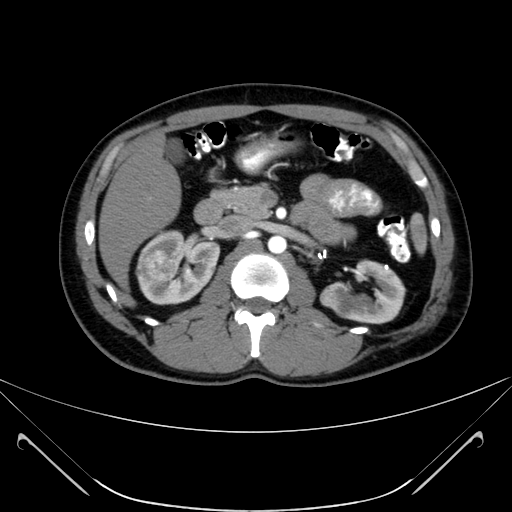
Picture 1: Axial slice of an arterial-phase CT, soft-tissue window (W 350, L 50), mean of 3 thin slices.
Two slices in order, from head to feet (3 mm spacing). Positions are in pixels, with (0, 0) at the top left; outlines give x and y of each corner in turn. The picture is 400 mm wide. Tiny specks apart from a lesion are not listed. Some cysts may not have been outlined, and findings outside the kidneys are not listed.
FINDINGS:
1. Right renal mass: 3.3 × 2.4 cm, about 100 HU; <outline>158 249 167 252 175 260 177 266 175 274 168 278 156 281 136 273 136 270 140 268 143 256</outline>.
2. The right kidney is seen; <outline>177 230 184 239 216 242 220 250 214 271 196 295 179 303 157 304 144 296 135 272 157 282 174 275 178 267 172 256 158 248 146 253 140 268 136 270 141 249 158 233</outline>.
3. Cyst in the lower pole of the left kidney: 1.6 × 1.2 cm, mean 20 HU; <outline>349 298 353 301 353 307 349 314 341 316 338 314 338 305 341 300</outline>.
4. Left kidney: <outline>362 260 387 265 404 288 402 303 396 317 382 323 363 323 342 317 352 310 353 300 348 297 340 300 337 314 322 303 321 293 327 285 341 281 349 283 352 295 363 293 374 299 373 288 378 287 370 275 367 280 357 281 352 272</outline>.
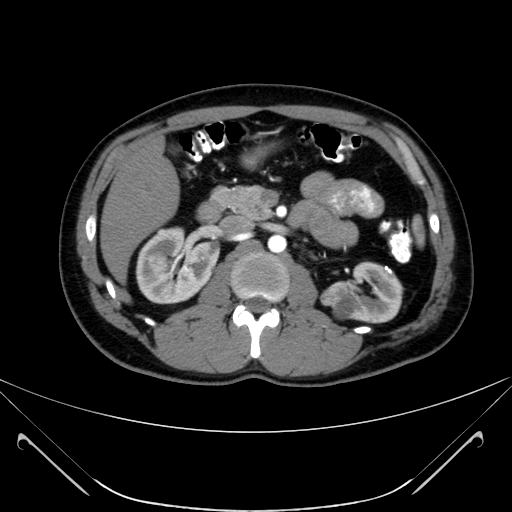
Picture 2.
FINDINGS:
1. The outer part of the right renal mass is seen (2.0 × 1.9 cm); <outline>158 253 166 255 171 264 168 273 157 277 152 275 146 261 151 255</outline>.
2. The right kidney is seen (7.0 × 6.0 cm); <outline>181 228 185 236 197 238 197 243 209 241 209 253 219 250 211 275 204 286 188 299 174 303 158 303 147 299 138 287 135 274 138 253 159 229</outline>.
3. A right renal cyst is seen (1.2 cm in long axis); <outline>217 240 219 242 219 249 210 253 210 242</outline>.
4. Cyst in the lower pole of the left kidney: 2.1 × 1.6 cm, mean 15 HU; <outline>347 296 355 300 355 306 351 316 343 319 338 319 334 317 332 308 335 302 343 297</outline>.
5. The picture shows the left kidney, <outline>362 262 371 262 388 268 396 275 402 289 396 315 379 323 368 323 349 318 356 306 356 300 351 296 343 297 332 307 323 303 321 296 333 283 352 278 354 266</outline>.
IMPRESSION: The right renal mass proved to be clear cell RCC.